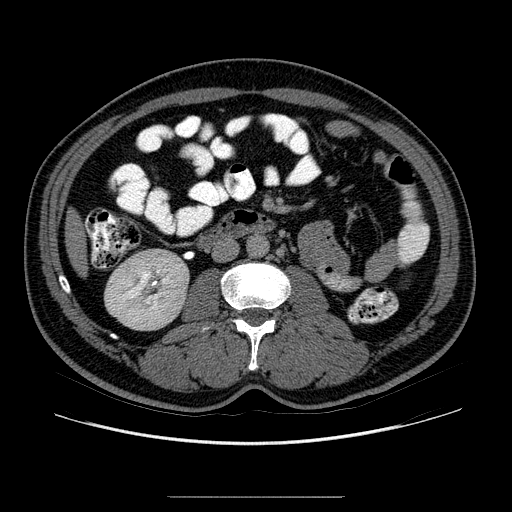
Picture 1: Delayed-phase CT, axial slice, soft-tissue window (W 450, L 110), mean of 5 thin slices.
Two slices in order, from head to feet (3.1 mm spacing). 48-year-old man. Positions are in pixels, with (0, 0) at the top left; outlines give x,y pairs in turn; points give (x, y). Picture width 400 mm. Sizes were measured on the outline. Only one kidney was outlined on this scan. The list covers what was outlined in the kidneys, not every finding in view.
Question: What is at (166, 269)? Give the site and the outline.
Answer: Right kidney, 7.2 × 6.0 cm, mean 180 HU; outline (149,249,173,252,185,264,189,277,180,312,172,322,157,329,138,330,119,322,109,314,105,305,104,292,109,276,120,263,134,253).
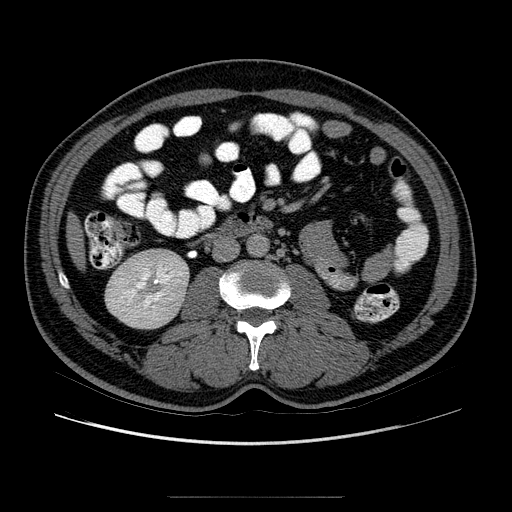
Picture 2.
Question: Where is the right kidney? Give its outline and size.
Answer: Outline (151,249,176,253,185,261,189,275,180,309,171,321,155,328,135,328,109,313,105,302,105,290,110,275,125,259,137,252), 7.2 × 6.0 cm, averaging 185 HU.